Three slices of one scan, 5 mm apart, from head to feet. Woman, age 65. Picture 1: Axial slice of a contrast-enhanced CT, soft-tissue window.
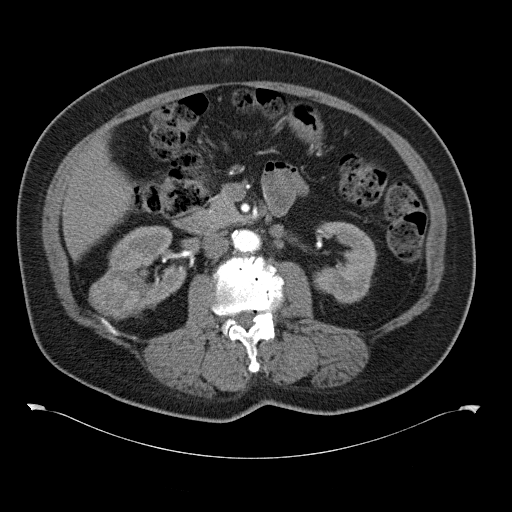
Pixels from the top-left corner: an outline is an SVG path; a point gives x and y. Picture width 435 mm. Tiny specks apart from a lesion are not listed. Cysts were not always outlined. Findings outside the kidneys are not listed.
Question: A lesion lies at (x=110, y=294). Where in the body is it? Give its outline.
Answer: Tumor in the middle part of the right kidney, 4.5 × 4.0 cm; outline M111 271L121 272L130 275L137 283L139 291V301L136 312L118 319L98 312L88 299L89 290L93 283Z.
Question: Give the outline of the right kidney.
Answer: Outline M142 226H163L171 232L170 248L180 253V259H168L164 262L160 257L154 260L147 268L148 273L145 282H154L155 268L158 267L157 274L161 275L163 268L173 263L184 266V280L167 297L137 312L136 310L140 300L137 283L130 275L122 271L107 272L109 267V255L117 241L130 231Z.
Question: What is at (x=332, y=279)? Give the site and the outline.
Answer: Left kidney, 7.2 × 5.7 cm; outline M322 223H350L363 230L373 244L376 256L369 287L365 295L350 303L338 301L332 294L317 289L313 282V274L320 269L344 262L343 253L350 248L334 236L322 238V245L317 248L316 230Z.
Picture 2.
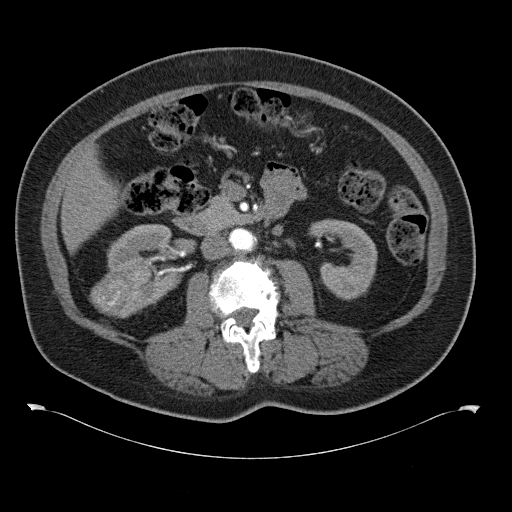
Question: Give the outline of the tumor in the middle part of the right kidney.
Answer: Outline M108 273H124L130 276L139 287L142 295L139 309L128 316L118 317L100 312L89 298L95 283Z, 4.6 × 3.9 cm.
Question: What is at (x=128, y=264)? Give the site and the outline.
Answer: Right kidney; outline M142 224H161L170 230L169 244L175 245L177 257L164 261L155 260L154 264L158 269L163 265L180 267L182 275L176 287L137 311L143 296L138 285L124 273L108 272L107 254L112 242L126 231Z.
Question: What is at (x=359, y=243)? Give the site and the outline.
Answer: Left kidney; outline M328 219L353 223L372 239L377 255L372 280L364 293L343 299L336 297L321 282L322 263L347 265L351 262L349 255L352 251L343 247L339 237L331 241L322 236L319 238L321 248L315 247L316 238L309 233L313 223Z.
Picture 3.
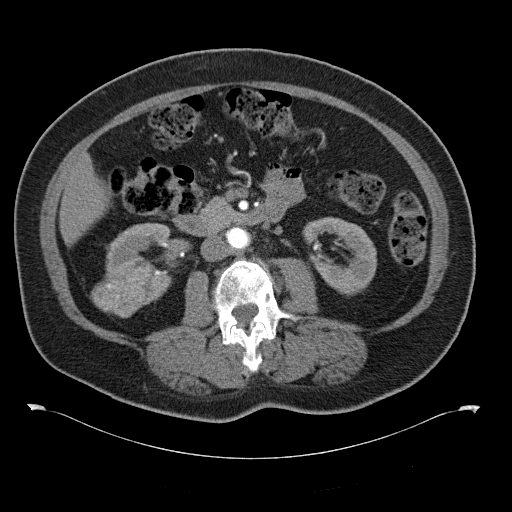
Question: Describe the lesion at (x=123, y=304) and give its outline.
Answer: Tumor in the middle part of the right kidney, 4.7 × 3.6 cm; outline M106 275L128 276L144 291L141 304L131 315L122 317L105 312L90 297L95 285Z.
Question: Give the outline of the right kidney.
Answer: Outline M159 223L169 228V238L173 239L176 250V265L170 268L171 282L161 296L140 306L145 292L138 283L125 274H106L108 246L119 233L133 225Z.
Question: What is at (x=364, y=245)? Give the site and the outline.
Answer: Left kidney, 7.5 × 5.3 cm; outline M333 217L354 223L364 230L376 253L374 274L365 288L347 295L324 281L309 258L313 252L312 245L306 244L303 235L307 223Z.
Tissue diagnosis of the tumor in the middle part of the right kidney: clear cell renal cell carcinoma.